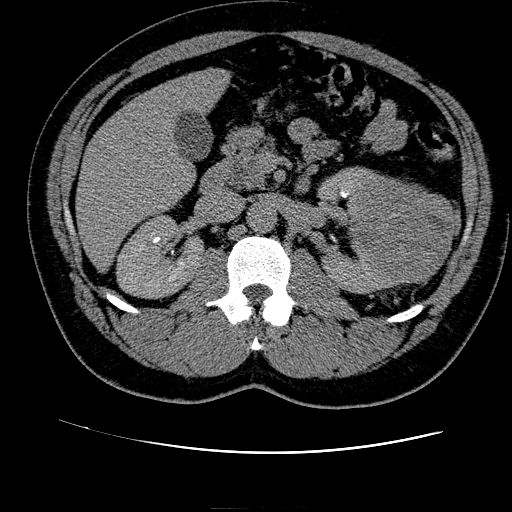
Axial slice of a contrast-enhanced CT (delayed phase), soft-tissue window (W 300, L 70), mean of 5 thin slices.
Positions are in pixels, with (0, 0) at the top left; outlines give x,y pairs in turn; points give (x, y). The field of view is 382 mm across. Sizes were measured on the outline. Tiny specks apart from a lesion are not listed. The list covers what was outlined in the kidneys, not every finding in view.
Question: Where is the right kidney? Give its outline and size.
Answer: Outline (167,215,177,223,186,225,202,239,204,247,199,266,178,292,169,296,147,299,126,293,119,285,116,273,122,248,141,224,154,217), 7.1 × 5.7 cm, about 85 HU.
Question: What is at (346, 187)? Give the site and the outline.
Answer: Left kidney (part 1 of 2); outline (363,168,347,201,341,199,339,205,347,208,351,223,349,227,337,228,330,219,322,226,317,211,320,199,317,194,322,181,343,169).
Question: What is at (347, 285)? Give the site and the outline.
Answer: Left kidney (part 2 of 2), about 75 HU; outline (333,233,338,238,342,252,351,257,356,253,365,271,392,286,366,294,341,289,322,266,323,253,320,248,323,237,331,243,329,234).
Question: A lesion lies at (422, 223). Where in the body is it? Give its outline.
Answer: Mass in the left kidney, 9.7 cm in long axis, mean 60 HU; outline (364,169,423,186,429,193,443,195,458,210,458,229,451,240,450,250,443,264,425,283,390,285,373,277,361,265,348,237,352,223,347,203,354,184).
The mass in the left kidney proved to be clear cell RCC.